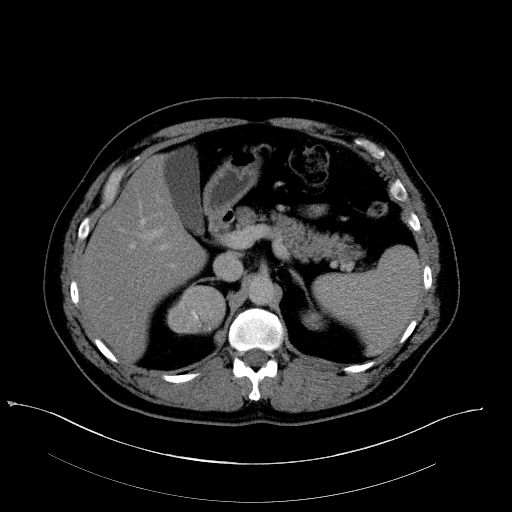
TECHNIQUE: Contrast-enhanced CT, axial slice, soft-tissue window (W 300, L 70).
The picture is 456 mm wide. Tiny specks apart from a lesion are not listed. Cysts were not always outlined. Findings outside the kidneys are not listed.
FINDINGS:
1. Right kidney: mean 60 HU.
2. A tumor in the upper pole of the right kidney is seen (53 × 45 mm, mean 80 HU).
3. Left kidney: 23 × 18 mm, about 25 HU.
IMPRESSION: The tumor in the upper pole of the right kidney proved to be clear cell renal cell carcinoma.